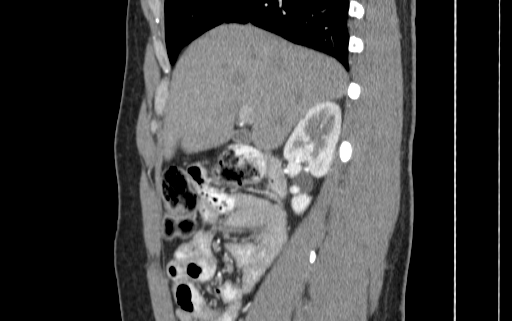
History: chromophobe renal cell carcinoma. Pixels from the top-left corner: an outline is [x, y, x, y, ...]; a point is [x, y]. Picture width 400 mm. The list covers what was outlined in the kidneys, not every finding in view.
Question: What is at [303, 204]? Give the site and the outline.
Answer: Right kidney (part 1 of 2), 18 × 14 mm; outline [298, 193, 305, 193, 310, 197, 310, 201, 305, 210, 298, 214, 293, 209, 292, 198].
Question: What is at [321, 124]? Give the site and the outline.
Answer: Right kidney (part 2 of 2), 61 × 39 mm; outline [329, 101, 338, 104, 341, 111, 340, 132, 327, 172, 315, 177, 288, 164, 283, 150, 307, 110, 316, 104].
Contrast-enhanced CT (arterial phase), sagittal reformat, soft-tissue window (W 400, L 40).